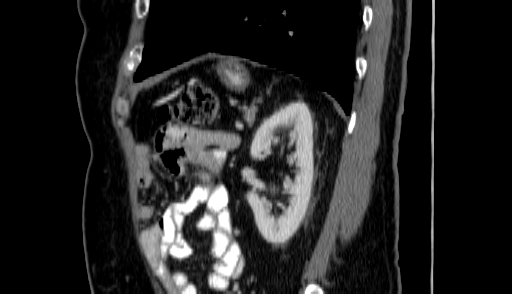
Sagittal reformat of a contrast-enhanced CT, soft-tissue window.
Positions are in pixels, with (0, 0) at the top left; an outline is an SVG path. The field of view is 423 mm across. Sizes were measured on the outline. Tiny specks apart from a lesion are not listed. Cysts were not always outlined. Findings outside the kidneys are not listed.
The left kidney is seen (122 mm in long axis); outline M292 100H302L307 103L312 116L313 174L310 199L296 232L288 241L274 245L261 235L247 194L262 185H276L279 190L273 195L268 190L258 193L272 202L275 200L286 202L287 195L281 191L284 177L292 178L294 175L291 171L294 167L289 165L286 156L294 150L288 146L291 137L288 130L281 128L277 134L280 141L261 160L252 159L250 149L253 136L264 119Z.